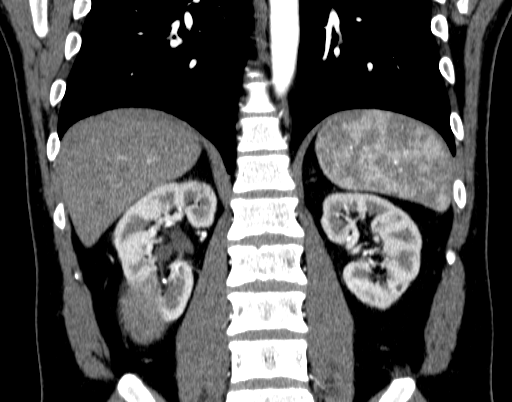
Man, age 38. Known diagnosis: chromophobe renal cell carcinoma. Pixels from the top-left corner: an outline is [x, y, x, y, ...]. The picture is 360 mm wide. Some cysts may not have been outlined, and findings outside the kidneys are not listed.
Outer part of the right renal mass: 47 × 36 mm; outline [152, 278, 159, 289, 159, 316, 167, 323, 159, 338, 149, 343, 139, 343, 123, 330, 118, 312, 119, 299, 126, 287, 126, 281, 140, 283]. The picture shows the right kidney, outline [192, 179, 207, 183, 217, 201, 212, 222, 207, 228, 196, 230, 185, 216, 177, 222, 180, 232, 191, 244, 190, 252, 184, 252, 182, 256, 191, 263, 193, 282, 185, 309, 174, 320, 167, 321, 159, 313, 160, 288, 155, 280, 150, 277, 140, 282, 129, 282, 125, 279, 113, 245, 112, 233, 126, 209, 149, 190, 166, 183]. Left kidney: outline [332, 193, 361, 193, 386, 199, 410, 216, 420, 234, 417, 273, 400, 296, 385, 309, 359, 300, 343, 279, 344, 267, 358, 257, 364, 256, 370, 261, 373, 277, 383, 276, 385, 272, 384, 264, 387, 256, 382, 241, 372, 226, 372, 216, 368, 214, 359, 216, 355, 211, 351, 213, 354, 220, 347, 243, 339, 245, 328, 238, 321, 222, 324, 199].
Arterial-phase CT, coronal reformat, soft-tissue window.